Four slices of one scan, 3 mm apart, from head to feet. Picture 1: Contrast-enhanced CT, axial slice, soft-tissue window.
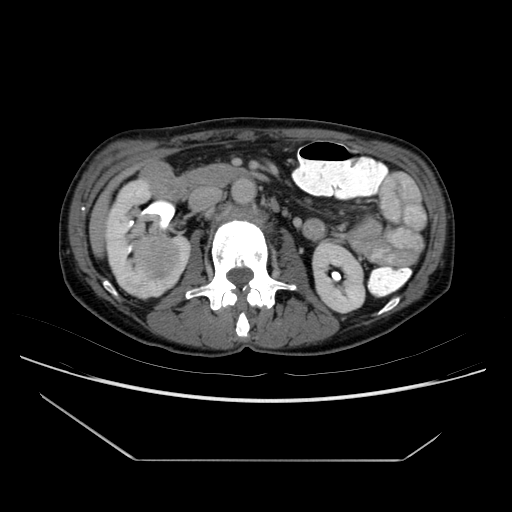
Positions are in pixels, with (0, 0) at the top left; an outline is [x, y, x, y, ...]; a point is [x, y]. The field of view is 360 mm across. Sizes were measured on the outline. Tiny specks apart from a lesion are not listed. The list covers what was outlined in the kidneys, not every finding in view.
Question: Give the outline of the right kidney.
Answer: Outline [136, 178, 147, 182, 160, 225, 166, 227, 172, 235, 186, 237, 190, 247, 186, 266, 177, 283, 158, 297, 146, 299, 136, 298, 120, 288, 109, 266, 106, 246, 106, 221, 116, 194, 126, 182].
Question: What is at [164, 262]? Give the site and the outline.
Answer: Right renal mass, 36 × 33 mm; outline [153, 229, 164, 231, 170, 235, 177, 245, 179, 252, 176, 266, 170, 274, 161, 278, 145, 277, 136, 270, 133, 261, 133, 242].
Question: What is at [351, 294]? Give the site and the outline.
Answer: Left kidney, 53 mm in long axis; outline [324, 241, 346, 248, 363, 272, 364, 301, 346, 313, 327, 306, 316, 289, 312, 256, 316, 247].
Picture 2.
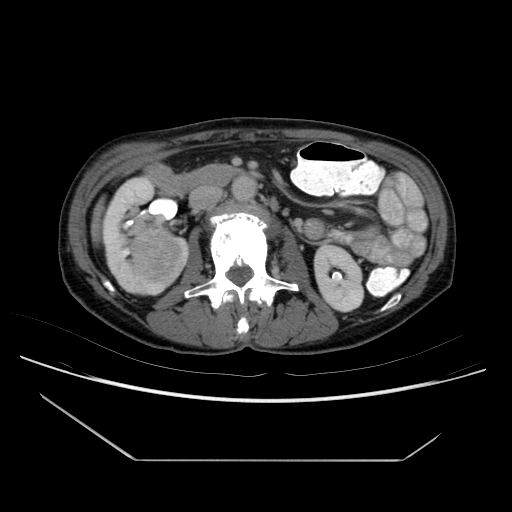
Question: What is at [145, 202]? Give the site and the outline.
Answer: Right kidney; outline [134, 176, 144, 176, 153, 184, 158, 199, 158, 212, 163, 222, 174, 234, 185, 239, 188, 247, 185, 266, 175, 281, 155, 295, 135, 294, 119, 287, 104, 255, 102, 221, 116, 189, 125, 180].
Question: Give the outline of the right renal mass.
Answer: Outline [139, 220, 159, 222, 172, 231, 180, 244, 180, 267, 166, 281, 146, 281, 132, 271, 128, 240, 130, 231], 47 × 38 mm.
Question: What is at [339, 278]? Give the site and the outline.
Answer: Left kidney, 50 × 33 mm; outline [324, 244, 335, 245, 346, 250, 361, 270, 363, 299, 359, 306, 350, 310, 342, 311, 334, 308, 323, 298, 319, 290, 314, 260, 318, 248].
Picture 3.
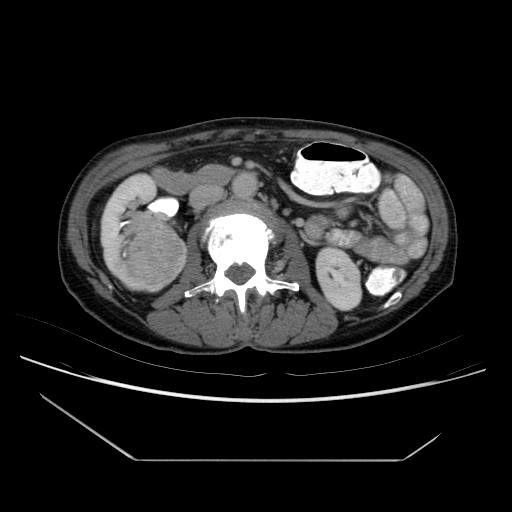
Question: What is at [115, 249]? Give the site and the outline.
Answer: Right kidney; outline [137, 173, 146, 173, 155, 182, 163, 216, 147, 212, 134, 215, 124, 233, 124, 262, 128, 275, 146, 287, 165, 285, 175, 277, 183, 265, 184, 245, 180, 238, 186, 246, 185, 263, 177, 276, 156, 292, 133, 291, 125, 288, 108, 269, 100, 244, 100, 219, 104, 205, 119, 182].
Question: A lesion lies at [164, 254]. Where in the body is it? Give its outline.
Answer: Right renal mass, 54 × 44 mm; outline [136, 214, 162, 216, 183, 244, 181, 268, 165, 284, 146, 286, 128, 274, 125, 262, 125, 233].
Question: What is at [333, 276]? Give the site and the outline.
Answer: Left kidney, 48 mm in long axis; outline [332, 247, 346, 252, 359, 272, 361, 299, 350, 309, 340, 309, 333, 306, 320, 286, 316, 260, 322, 248].
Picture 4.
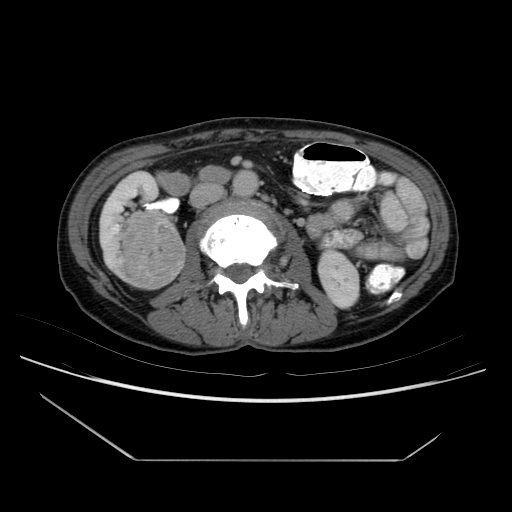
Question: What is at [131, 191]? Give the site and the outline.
Answer: Right kidney; outline [137, 171, 146, 171, 154, 176, 166, 215, 155, 210, 139, 210, 132, 214, 119, 234, 119, 268, 131, 284, 154, 290, 134, 288, 115, 276, 104, 263, 99, 243, 99, 217, 103, 203, 119, 179].
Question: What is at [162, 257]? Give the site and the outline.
Answer: Right renal mass, 57 × 47 mm; outline [139, 211, 156, 211, 171, 218, 185, 247, 182, 266, 175, 278, 154, 289, 132, 284, 120, 269, 120, 234, 132, 214].
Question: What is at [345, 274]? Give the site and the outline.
Answer: Left kidney, 43 mm in long axis; outline [334, 251, 341, 253, 352, 263, 357, 272, 358, 297, 348, 307, 336, 306, 322, 286, 318, 264, 320, 256, 324, 252].
Pathology of the right renal mass: renal cell carcinoma of the clear cell type.